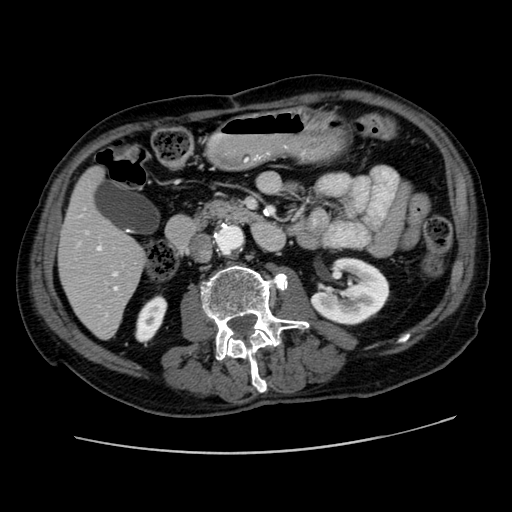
TECHNIQUE: Contrast-enhanced CT, axial slice, soft-tissue window.
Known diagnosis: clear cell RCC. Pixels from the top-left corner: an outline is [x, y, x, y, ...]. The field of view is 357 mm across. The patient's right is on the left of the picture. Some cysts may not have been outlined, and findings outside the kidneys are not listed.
FINDINGS:
1. Right kidney: 35 × 18 mm; outline [159, 296, 164, 298, 167, 304, 166, 311, 154, 337, 144, 342, 137, 340, 134, 335, 135, 325, 143, 304, 154, 297].
2. The picture shows the left kidney, 55 × 47 mm; outline [342, 258, 354, 258, 368, 263, 379, 269, 388, 285, 388, 294, 382, 308, 363, 321, 353, 324, 339, 323, 320, 314, 311, 300, 317, 291, 330, 288, 338, 293, 353, 282, 347, 273, 339, 273, 333, 269, 333, 262].